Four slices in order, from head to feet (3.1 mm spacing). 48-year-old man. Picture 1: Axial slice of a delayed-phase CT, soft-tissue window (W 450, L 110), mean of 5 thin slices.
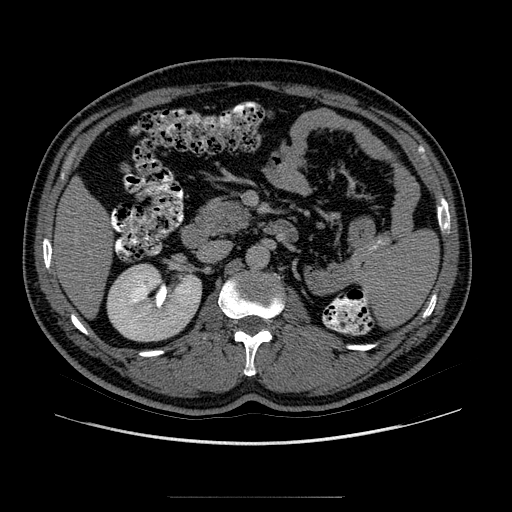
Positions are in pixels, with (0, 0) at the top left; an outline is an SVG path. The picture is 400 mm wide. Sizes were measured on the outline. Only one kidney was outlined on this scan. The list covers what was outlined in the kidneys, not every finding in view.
The picture shows the right kidney, 7.8 × 6.3 cm; outline M145 263L153 265L167 285L172 277L177 279L186 274L198 276L202 285L198 307L188 323L170 337L156 341H135L124 336L109 320V290L119 275L134 265Z.
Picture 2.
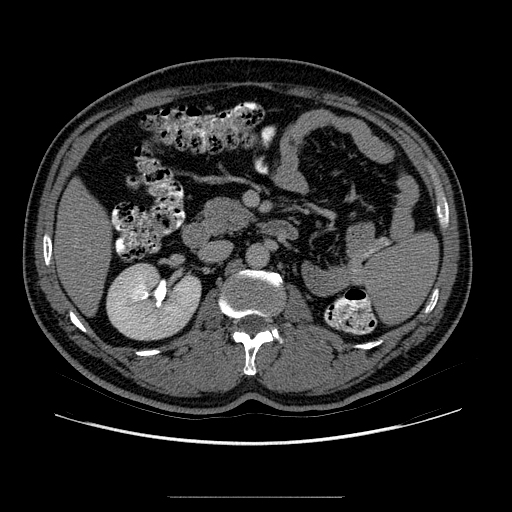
Right kidney: 7.8 × 6.2 cm; outline M146 263L154 266L161 278L176 276L179 280L181 276L188 275L199 279L201 290L196 308L188 322L176 333L159 339L138 340L125 335L110 323L106 304L109 287L116 276L134 264Z.
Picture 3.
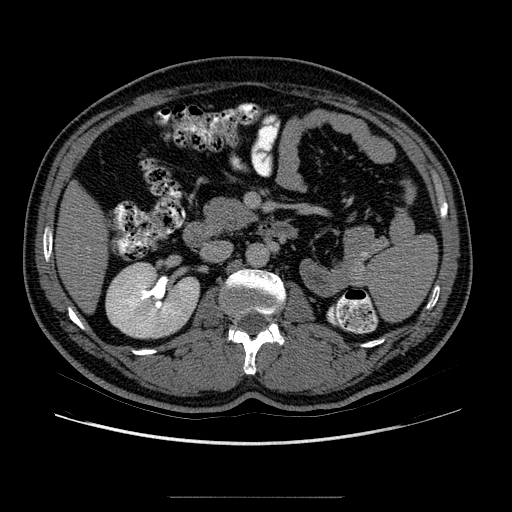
Right kidney: 7.7 cm in long axis; outline M136 262H145L156 267L158 275L174 276L176 281L187 276L196 278L199 293L188 320L177 331L156 338H137L125 334L109 321L106 296L114 276Z.
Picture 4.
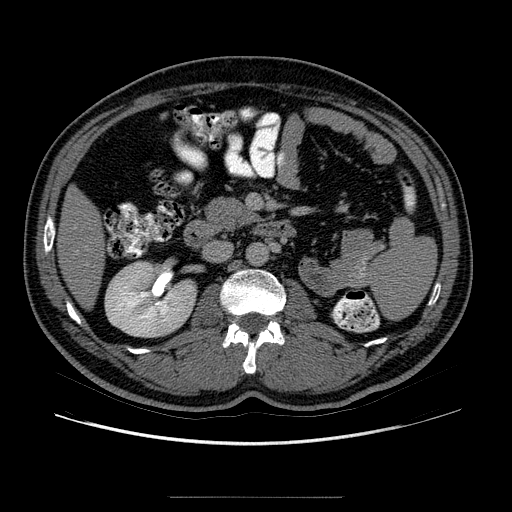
Right kidney: 7.4 × 6.2 cm; outline M136 261H148L170 273L172 282L185 279L193 280L196 285V296L185 322L172 332L156 337L133 336L109 323L105 309L106 292L111 278L124 267Z.